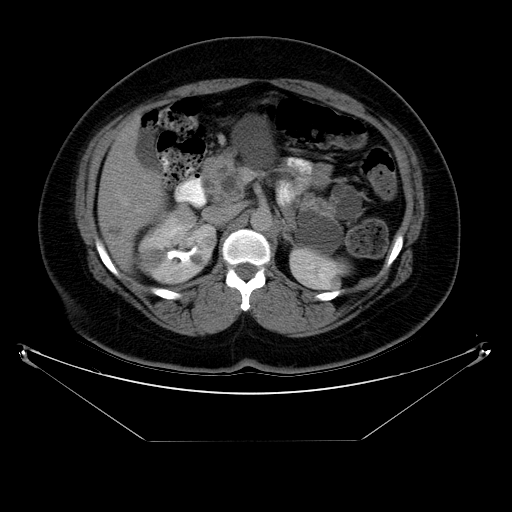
TECHNIQUE: Contrast-enhanced CT, axial slice, soft-tissue window.
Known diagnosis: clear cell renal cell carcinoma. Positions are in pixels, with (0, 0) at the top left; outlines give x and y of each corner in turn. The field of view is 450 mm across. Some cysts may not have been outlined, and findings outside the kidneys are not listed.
FINDINGS:
1. The right kidney is seen (74 × 61 mm); <outline>178 207 189 207 201 221 212 225 216 230 217 241 212 256 204 269 189 280 176 284 162 284 143 271 160 267 165 261 165 254 159 249 152 248 138 256 138 244 162 214</outline>.
2. Left kidney: 57 × 33 mm; <outline>305 247 318 254 344 258 352 266 351 272 342 277 340 288 306 287 293 277 290 270 291 249</outline>.